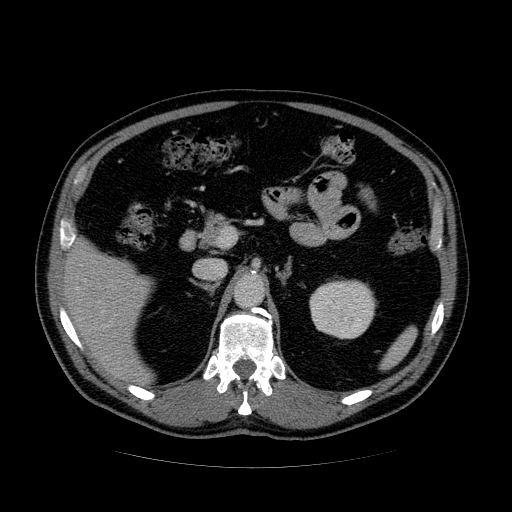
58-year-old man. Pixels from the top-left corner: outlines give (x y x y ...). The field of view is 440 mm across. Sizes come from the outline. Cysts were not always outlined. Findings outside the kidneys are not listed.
- Left kidney: 59 × 54 mm; outline (353 279 368 285 373 292 375 306 373 318 365 332 352 339 341 339 316 329 312 321 309 301 319 285 335 280)
Axial slice of a venous-phase CT, soft-tissue window (W 400, L 90).